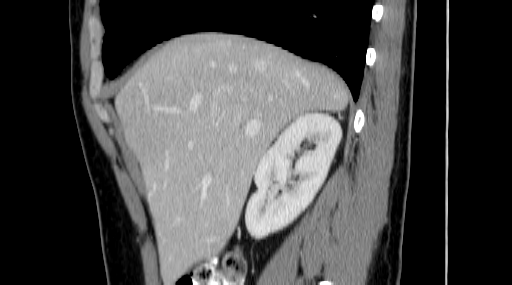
Sagittal reformat of a contrast-enhanced CT, soft-tissue window.
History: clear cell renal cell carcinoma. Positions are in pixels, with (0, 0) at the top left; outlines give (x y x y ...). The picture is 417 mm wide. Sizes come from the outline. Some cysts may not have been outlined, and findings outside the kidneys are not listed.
Right kidney: outline (304 113 330 114 338 120 342 136 318 192 284 229 263 238 253 238 247 229 245 212 250 196 257 188 254 172 260 159 286 126).